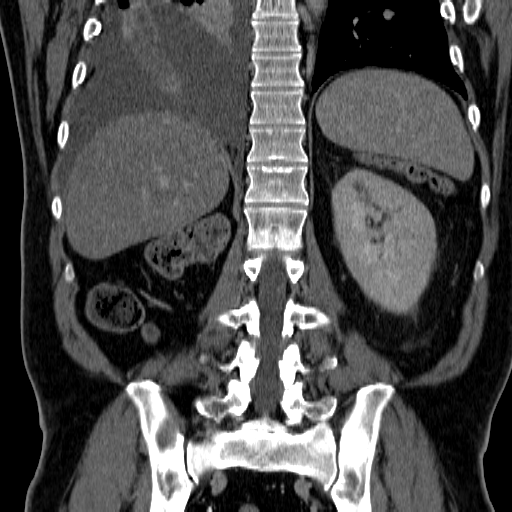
Venous-phase CT, coronal reformat, soft-tissue window (W 450, L 110).
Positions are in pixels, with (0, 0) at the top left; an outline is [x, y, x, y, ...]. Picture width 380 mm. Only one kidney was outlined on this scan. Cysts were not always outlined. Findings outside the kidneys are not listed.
Left kidney: 116 mm in long axis, averaging 110 HU; outline [356, 167, 371, 170, 407, 189, 424, 204, 433, 218, 436, 230, 436, 260, 416, 306, 409, 314, 396, 314, 382, 309, 367, 298, 348, 268, 335, 239, 331, 189, 336, 181].